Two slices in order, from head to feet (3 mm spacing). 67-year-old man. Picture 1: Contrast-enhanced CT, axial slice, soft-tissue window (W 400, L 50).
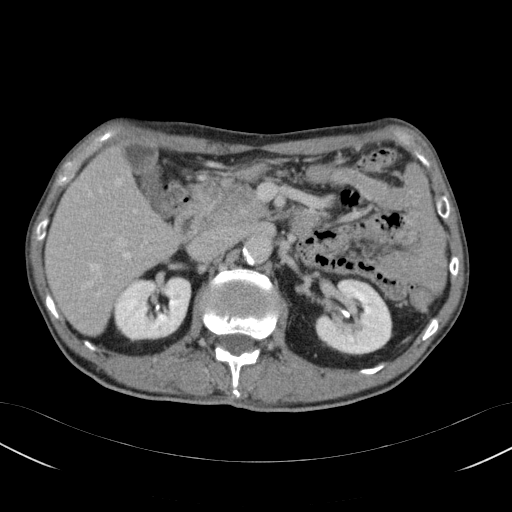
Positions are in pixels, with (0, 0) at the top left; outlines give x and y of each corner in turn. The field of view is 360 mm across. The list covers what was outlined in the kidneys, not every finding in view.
[{"finding": "right kidney", "details": "6.1 × 4.6 cm", "outline": "<outline>157 276 163 276 165 280 174 276 188 279 191 289 186 315 174 332 159 338 133 340 117 329 114 305 118 295 134 280 153 280</outline>"}, {"finding": "left kidney", "details": "5.7 × 5.3 cm", "outline": "<outline>341 279 361 280 378 292 385 302 390 317 391 332 381 348 361 354 345 353 326 346 319 338 315 322 323 313 321 301</outline>"}]
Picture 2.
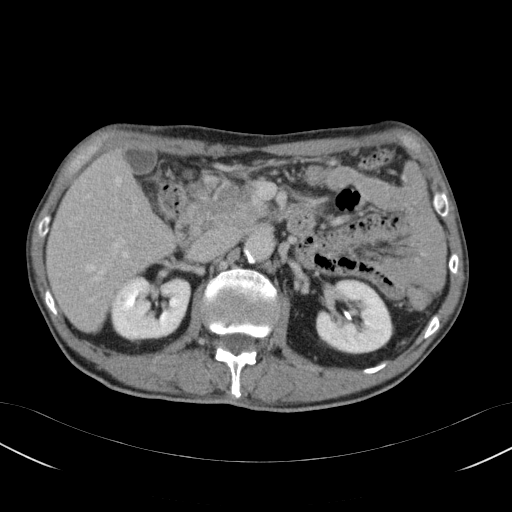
[{"finding": "right kidney", "details": "6.2 × 4.8 cm", "outline": "<outline>142 276 152 283 161 276 163 282 176 277 185 279 190 286 185 315 173 332 157 338 132 340 119 335 112 324 111 306 117 290 134 277</outline>"}, {"finding": "left kidney", "details": "5.6 × 5.1 cm", "outline": "<outline>354 279 368 285 384 303 393 328 388 341 380 348 368 352 351 353 340 351 320 338 316 328 316 319 318 311 324 308 321 301 324 293 339 280</outline>"}]